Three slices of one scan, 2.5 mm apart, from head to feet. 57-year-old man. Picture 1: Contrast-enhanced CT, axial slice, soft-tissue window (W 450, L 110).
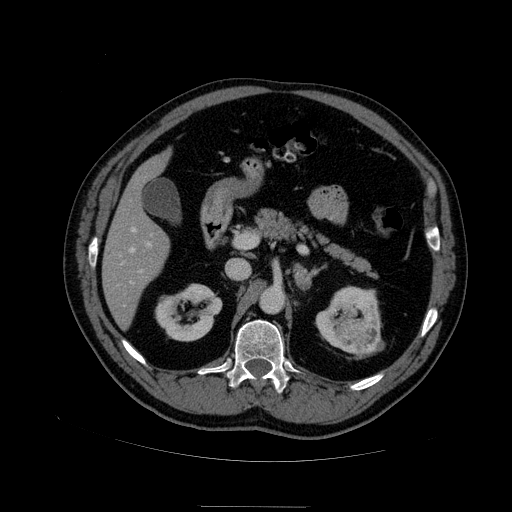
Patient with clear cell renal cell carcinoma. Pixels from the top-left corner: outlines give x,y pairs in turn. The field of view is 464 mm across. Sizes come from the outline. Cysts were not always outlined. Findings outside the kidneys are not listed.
[{"finding": "right kidney", "details": "63 × 50 mm", "outline": "(193,283,207,286,222,303,221,309,214,316,211,328,202,337,190,341,171,338,156,320,155,309,159,297,174,294)"}, {"finding": "left kidney", "details": "averaging 145 HU", "outline": "(346,286,372,288,376,292,381,326,379,321,369,315,349,314,343,317,336,330,342,343,351,353,334,347,320,337,315,317,328,306,335,291)"}, {"finding": "tumor in the upper pole of the left kidney", "details": "48 × 38 mm, averaging 120 HU", "outline": "(348,315,358,317,369,316,380,324,385,347,381,351,366,357,358,357,348,351,339,337,337,329,339,322)"}]
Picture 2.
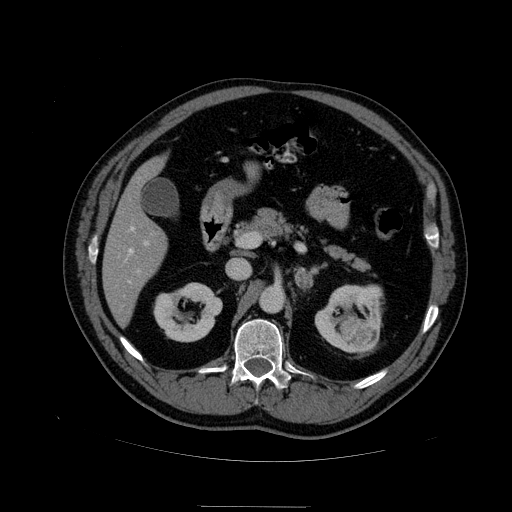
[{"finding": "right kidney", "details": "64 mm in long axis", "outline": "(190,282,198,282,208,286,222,301,222,309,215,317,213,327,204,337,191,342,168,338,153,314,156,296)"}, {"finding": "left kidney", "outline": "(346,284,377,284,381,286,384,297,380,331,373,321,364,319,353,305,357,315,347,315,338,325,338,333,353,352,345,352,322,338,315,326,315,314,326,304,335,288)"}, {"finding": "tumor in the upper pole of the left kidney", "details": "42 × 34 mm, mean 120 HU", "outline": "(348,315,356,315,358,318,373,321,376,324,379,332,378,347,368,352,353,352,339,333,339,323)"}]
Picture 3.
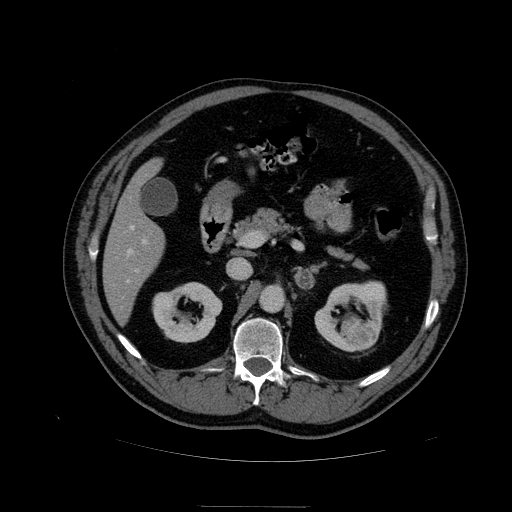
[{"finding": "right kidney", "details": "65 mm in long axis, about 150 HU", "outline": "(194,281,213,291,221,300,222,309,204,338,194,342,178,342,166,338,156,324,152,313,152,300,158,292,170,291)"}, {"finding": "left kidney", "details": "averaging 145 HU", "outline": "(369,280,381,281,386,289,386,308,378,336,375,325,366,319,366,310,363,309,363,313,350,303,350,310,359,317,354,314,345,317,336,328,349,346,362,351,344,351,322,338,315,327,315,313,324,305,335,286)"}, {"finding": "tumor in the upper pole of the left kidney", "details": "37 mm in long axis, averaging 120 HU", "outline": "(354,315,363,320,371,321,376,328,377,337,376,342,371,347,363,350,358,350,350,346,340,332,340,326,344,317)"}]